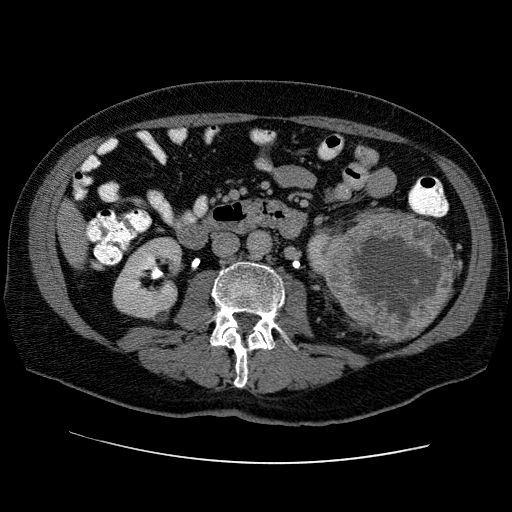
Picture 1: Axial slice of a contrast-enhanced CT (delayed phase), soft-tissue window (W 450, L 110).
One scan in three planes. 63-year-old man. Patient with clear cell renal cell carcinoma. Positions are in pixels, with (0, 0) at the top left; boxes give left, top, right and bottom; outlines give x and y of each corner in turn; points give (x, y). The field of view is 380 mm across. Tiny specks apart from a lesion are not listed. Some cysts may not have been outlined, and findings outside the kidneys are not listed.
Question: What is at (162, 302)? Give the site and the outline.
Answer: Right kidney, 6.7 × 4.7 cm; <outline>168 237 173 239 181 251 181 265 172 279 177 294 168 311 158 310 153 318 120 311 113 303 112 292 129 256 152 239</outline>.
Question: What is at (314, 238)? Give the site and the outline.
Answer: Left kidney; <outline>318 229 326 229 334 235 324 251 322 276 312 270 307 256 309 239</outline>.
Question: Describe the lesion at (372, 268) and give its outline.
Answer: Left renal mass, 10.2 cm in long axis; <outline>367 209 399 210 433 221 448 240 456 263 451 296 419 334 403 341 394 342 357 325 332 297 323 276 324 256 330 240 355 224 357 215</outline>.
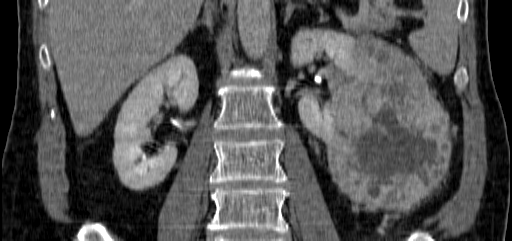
Picture 2: Coronal reformat of a delayed-phase CT, soft-tissue window.
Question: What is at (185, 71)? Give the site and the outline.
Answer: Right kidney (part 1 of 2); <outline>174 55 186 55 195 67 198 82 197 96 192 106 185 112 180 112 175 106 168 108 162 106 161 108 164 114 162 121 150 124 153 140 142 146 146 153 152 156 166 140 172 140 175 142 177 150 175 161 159 183 145 189 131 189 122 184 113 160 114 131 121 105 144 75</outline>.
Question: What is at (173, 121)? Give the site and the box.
Answer: Right kidney (part 2 of 2), 0.8 × 0.7 cm; <box>170 117 180 125</box>.
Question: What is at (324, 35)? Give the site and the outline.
Answer: Left kidney; <outline>302 28 328 28 353 37 346 51 345 69 352 80 339 85 330 93 327 106 330 123 325 142 302 126 298 112 299 97 306 87 318 87 322 91 319 95 322 98 329 95 325 79 316 84 313 73 308 72 306 66 294 68 290 60 292 38</outline>.
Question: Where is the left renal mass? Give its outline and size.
Answer: <outline>366 32 371 32 399 47 416 60 432 94 443 105 449 116 453 143 448 173 438 189 407 212 379 208 374 212 363 210 341 191 333 182 328 168 326 141 331 123 328 106 331 93 339 85 351 82 352 77 346 69 348 47 356 36</outline>, 13.8 cm in long axis.
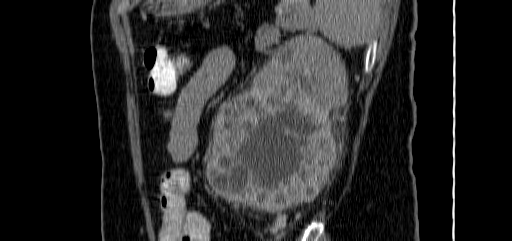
Picture 3: Sagittal reformat of a contrast-enhanced CT (delayed phase), soft-tissue window.
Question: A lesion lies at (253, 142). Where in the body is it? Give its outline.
Answer: Left renal mass, 14.2 cm in long axis; <outline>313 32 339 52 347 73 348 98 342 108 329 114 331 131 338 148 337 165 312 202 279 212 259 212 249 206 227 202 213 192 204 172 210 153 212 123 218 107 250 86 256 73 277 45 297 34</outline>.
In three dimensions the left renal mass is 10.3 × 9.9 cm across and 14.1 cm from top to bottom, with a volume near 630 mL.